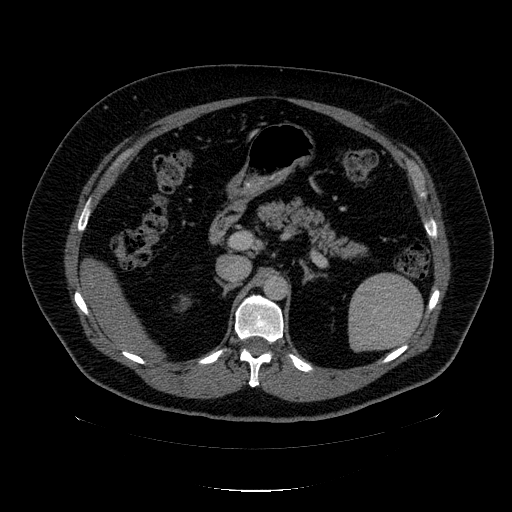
Picture 1: Contrast-enhanced CT, axial slice, soft-tissue window.
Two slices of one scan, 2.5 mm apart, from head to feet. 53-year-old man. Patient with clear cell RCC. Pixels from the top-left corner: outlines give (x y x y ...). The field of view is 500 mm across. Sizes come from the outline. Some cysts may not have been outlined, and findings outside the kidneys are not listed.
- Right kidney: 16 × 12 mm; outline (182 296 189 298 191 302 187 309 182 311 178 309 178 305)
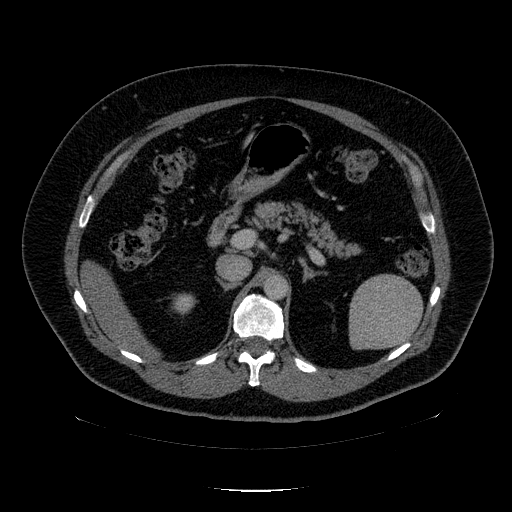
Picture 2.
- Right kidney: 25 × 21 mm; outline (179 293 190 293 194 296 196 302 189 312 182 314 174 311 172 308 173 297)